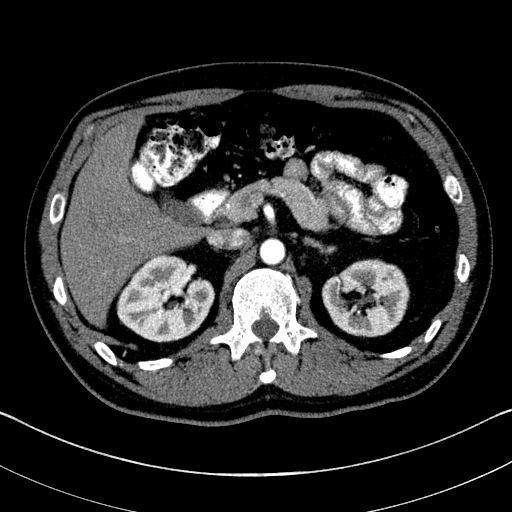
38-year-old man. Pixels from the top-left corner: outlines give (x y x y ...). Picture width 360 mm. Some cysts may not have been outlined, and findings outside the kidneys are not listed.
The right kidney is seen (70 mm in long axis); outline (160 256 175 256 185 261 193 278 207 280 214 294 206 317 196 330 168 341 150 340 134 333 119 321 116 309 119 294 133 273 148 260). Left kidney: 62 mm in long axis; outline (378 259 397 267 402 272 409 290 409 298 400 321 388 332 374 336 355 335 341 330 328 313 322 297 322 288 326 279 357 261).
Axial slice of a contrast-enhanced CT (arterial phase), soft-tissue window (W 300, L 70).